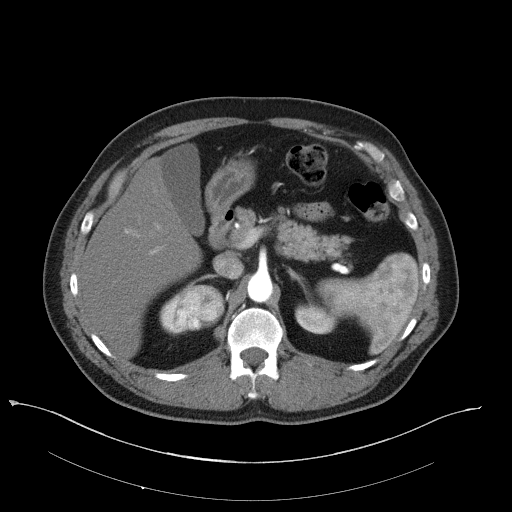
TECHNIQUE: Contrast-enhanced CT (arterial phase), axial slice, soft-tissue window.
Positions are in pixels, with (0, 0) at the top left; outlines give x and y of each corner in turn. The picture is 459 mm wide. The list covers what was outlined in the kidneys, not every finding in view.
FINDINGS:
1. The right kidney is seen; <outline>183 288 177 302 174 322 179 330 186 331 173 335 163 330 159 321 159 312 166 300</outline>.
2. A right renal mass is seen (50 × 42 mm); <outline>186 285 211 285 222 295 223 311 215 323 198 330 181 330 175 322 178 302</outline>.
3. The picture shows the left kidney, 41 mm in long axis; <outline>314 303 322 306 335 315 338 321 334 329 330 332 322 334 314 333 305 330 297 323 295 318 295 308 297 305 300 304</outline>.
IMPRESSION: The right renal mass proved to be clear cell renal cell carcinoma.